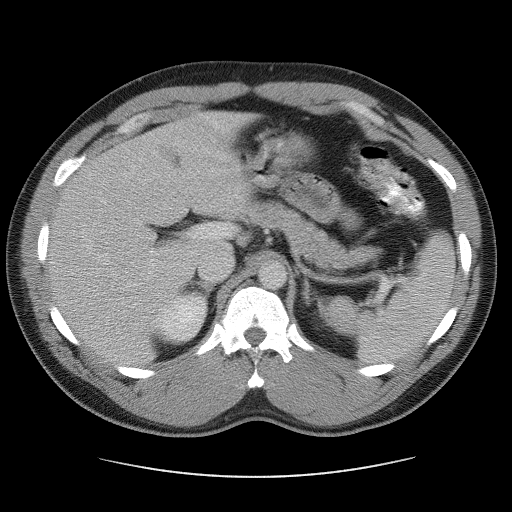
Picture 1: Axial slice of a contrast-enhanced CT, soft-tissue window (W 400, L 40).
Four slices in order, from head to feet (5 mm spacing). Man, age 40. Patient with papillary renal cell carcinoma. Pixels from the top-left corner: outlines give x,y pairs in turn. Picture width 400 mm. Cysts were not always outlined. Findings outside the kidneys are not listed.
The right kidney is seen (34 × 24 mm, mean 145 HU); outline (190,296,199,298,202,301,202,310,196,323,188,328,179,331,172,329,165,323,164,319,165,310,175,300,178,298).
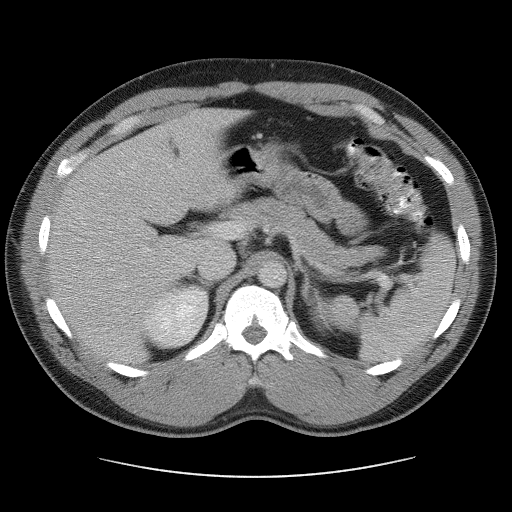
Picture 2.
The right kidney is seen (52 mm in long axis, about 145 HU); outline (192,285,201,287,207,296,207,307,202,323,179,342,168,343,158,338,149,321,150,311,157,300,177,288). Left kidney: about 70 HU; outline (318,303,321,304,328,323,322,323,314,315).
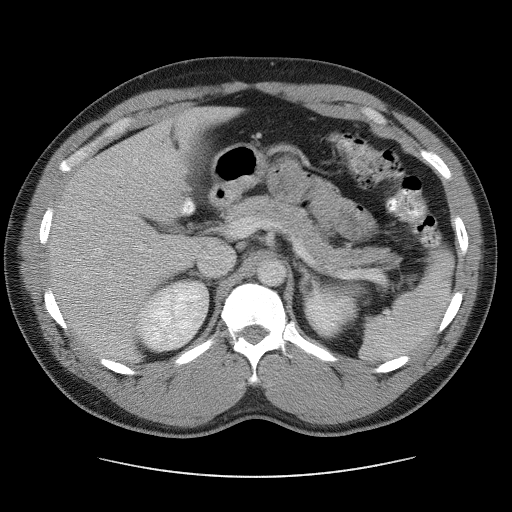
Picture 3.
Right kidney: 64 × 44 mm, mean 150 HU; outline (192,279,203,282,208,301,202,323,188,340,177,346,153,347,144,338,138,315,144,304,158,289,170,282). The left kidney is seen (46 × 41 mm, mean 105 HU); outline (314,284,343,285,355,288,357,291,348,307,347,322,333,336,325,336,317,331,305,315,304,298).
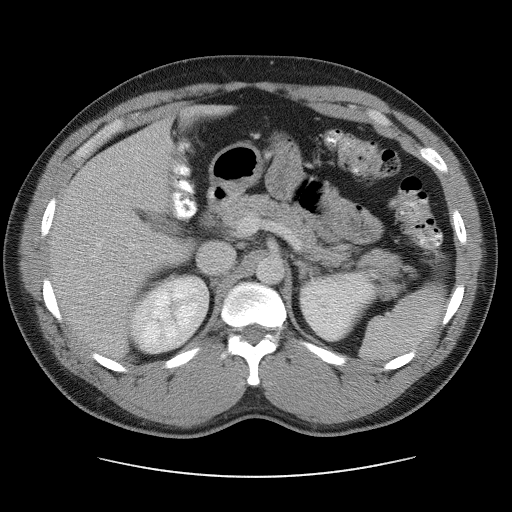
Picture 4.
The picture shows the right kidney, 70 mm in long axis, mean 150 HU; outline (168,276,201,277,208,292,208,301,202,321,191,336,179,346,163,350,144,347,133,332,133,313,147,291). The left kidney is seen (60 mm in long axis, averaging 130 HU); outline (361,273,372,283,374,293,372,299,345,337,337,340,324,338,306,322,301,311,301,287,310,277).